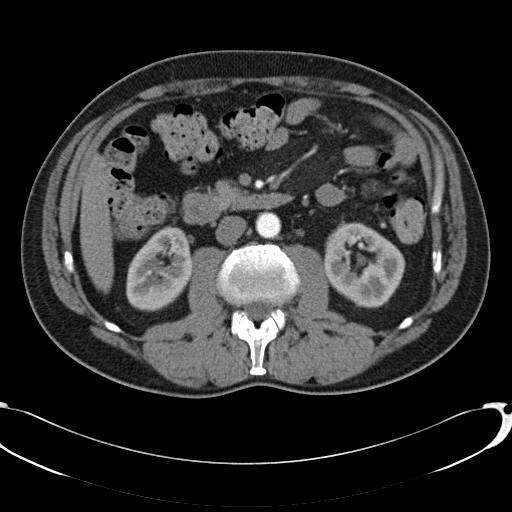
TECHNIQUE: Contrast-enhanced CT (arterial phase), axial slice, soft-tissue window.
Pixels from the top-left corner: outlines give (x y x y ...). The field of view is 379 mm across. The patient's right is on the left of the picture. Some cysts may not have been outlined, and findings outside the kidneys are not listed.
FINDINGS:
1. The picture shows the right kidney, 67 × 44 mm; outline (167 227 178 228 187 239 191 271 185 286 174 301 160 309 136 308 130 303 126 292 132 260 155 232).
2. The picture shows the left kidney, 68 × 57 mm; outline (361 223 389 240 401 253 404 261 401 279 383 304 375 307 357 305 338 293 329 282 324 268 325 244 328 235 340 224).